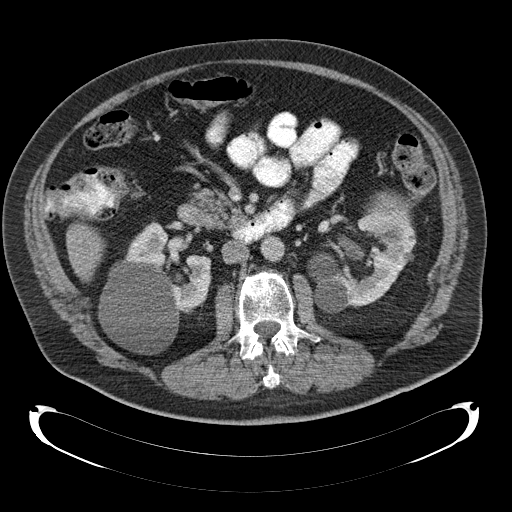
Picture 1: Axial slice of a contrast-enhanced CT (venous phase), soft-tissue window (W 400, L 40).
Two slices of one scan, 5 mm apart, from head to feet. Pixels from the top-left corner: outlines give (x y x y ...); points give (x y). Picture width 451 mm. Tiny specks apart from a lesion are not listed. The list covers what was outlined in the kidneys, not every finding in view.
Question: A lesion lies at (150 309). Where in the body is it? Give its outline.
Answer: Right renal cyst, 89 mm in long axis; outline (117 261 148 262 161 267 169 277 179 318 174 338 159 352 147 354 121 346 107 336 98 317 100 297 110 268).
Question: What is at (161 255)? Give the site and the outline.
Answer: Right kidney (part 1 of 2); outline (152 222 163 227 169 238 181 238 185 246 179 253 179 263 171 262 167 270 165 264 162 268 144 260 124 259 131 241).
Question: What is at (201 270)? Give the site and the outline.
Answer: Right kidney (part 2 of 2), 54 × 38 mm; outline (194 255 205 256 209 258 210 262 210 279 206 297 200 305 186 312 179 311 176 305 169 276 173 279 175 273 179 273 181 278 179 284 188 283 187 275 182 268 186 266 187 257).
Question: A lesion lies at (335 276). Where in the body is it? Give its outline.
Answer: Left renal cyst or adjoining cysts, 55 × 31 mm; outline (319 253 326 253 333 257 346 285 349 297 346 306 337 312 324 311 314 300 318 283 309 275 307 267 313 256).
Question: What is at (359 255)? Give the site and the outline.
Answer: Left kidney (part 1 of 2), 25 × 16 mm; outline (345 238 357 244 363 250 363 256 360 259 354 259 347 255 340 255 339 242).
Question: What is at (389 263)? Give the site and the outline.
Answer: Left kidney (part 2 of 2); outline (364 215 369 216 377 228 384 231 383 234 388 242 400 240 405 227 412 227 415 231 415 244 411 251 405 252 402 257 407 262 384 295 365 305 347 305 350 296 342 277 342 267 346 265 353 277 360 280 373 272 372 266 366 266 365 263 372 244 381 250 385 248 377 238 367 236 359 230 359 219).
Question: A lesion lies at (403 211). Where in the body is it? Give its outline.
Answer: Outer part of the mass in the left kidney, 47 × 37 mm; outline (390 190 399 194 409 204 412 226 405 227 399 240 388 241 383 234 384 231 378 228 369 216 364 214 365 210 364 207 369 203 370 197 376 192).
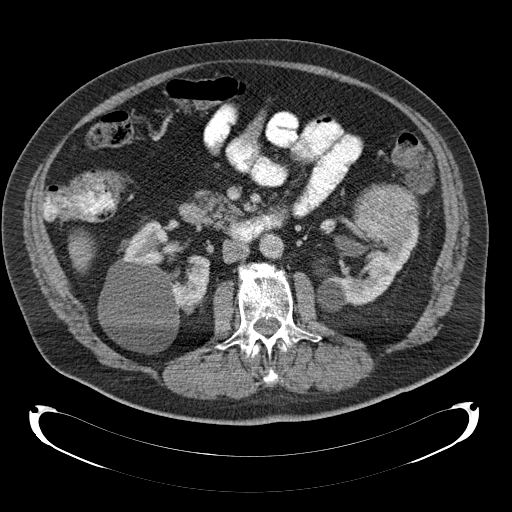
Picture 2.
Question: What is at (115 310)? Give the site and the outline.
Answer: Right renal cyst, 89 × 72 mm; outline (120 259 153 264 169 276 178 306 179 322 174 338 162 350 148 353 122 346 107 335 100 323 97 307 109 267).
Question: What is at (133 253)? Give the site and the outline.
Answer: Right kidney (part 1 of 2); outline (151 221 157 221 161 226 167 227 169 240 177 241 183 246 176 252 174 260 168 261 165 255 157 265 122 258 124 250 129 246 129 239).
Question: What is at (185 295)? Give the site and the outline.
Answer: Right kidney (part 2 of 2), 51 mm in long axis; outline (195 255 203 256 209 262 209 279 203 298 194 306 187 305 183 309 179 308 175 300 173 285 167 273 172 273 179 268 179 274 176 279 182 283 187 280 185 277 188 264 187 257).
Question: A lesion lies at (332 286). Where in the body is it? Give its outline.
Answer: Left renal cyst or adjoining cysts, 48 × 26 mm; outline (322 259 325 261 318 264 328 269 326 274 335 276 345 290 346 303 332 312 324 310 317 299 319 286 325 278 315 273 314 264).
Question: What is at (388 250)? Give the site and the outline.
Answer: Left kidney; outline (354 224 370 238 381 238 387 242 400 242 418 233 415 247 381 295 361 305 347 303 345 289 336 276 343 276 343 263 349 267 349 273 352 277 357 277 371 249 356 256 342 256 339 243 344 238 365 246 373 242 354 234 352 229).
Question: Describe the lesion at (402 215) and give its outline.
Answer: Mass in the left kidney, 62 × 51 mm; outline (373 184 393 184 412 192 418 205 418 232 400 242 370 237 355 224 353 217 354 204 364 188).
Tissue diagnosis of the mass in the left kidney: clear cell renal cell carcinoma.